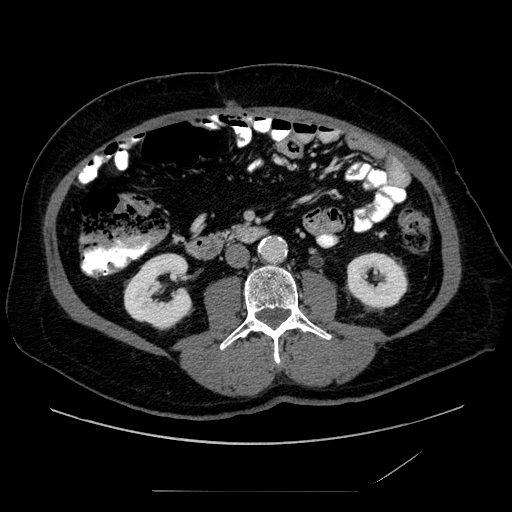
Picture 1: Contrast-enhanced CT, axial slice, soft-tissue window (W 400, L 90).
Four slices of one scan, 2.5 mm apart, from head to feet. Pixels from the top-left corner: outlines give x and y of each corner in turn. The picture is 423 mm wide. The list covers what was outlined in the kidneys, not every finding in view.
The picture shows the right kidney, 6.6 cm in long axis, about 175 HU; <outline>163 253 173 253 186 261 189 278 177 284 170 280 168 275 160 276 159 280 168 285 162 293 153 297 168 300 171 291 185 287 191 299 191 308 171 327 158 329 134 319 124 307 124 291 146 261</outline>. The left kidney is seen (5.4 × 4.6 cm, averaging 175 HU); <outline>371 252 386 254 398 261 405 271 408 282 407 290 398 302 391 306 376 308 366 305 353 297 349 290 347 268 350 261</outline>.
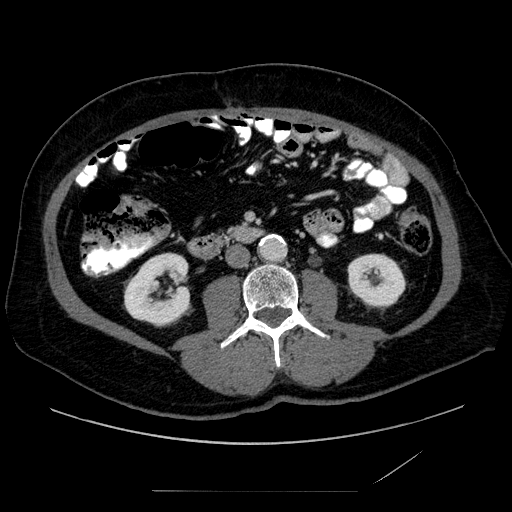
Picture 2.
Right kidney: 6.6 × 5.3 cm; <outline>172 252 181 255 188 264 188 278 184 284 189 288 190 307 180 319 164 326 133 318 124 306 126 285 144 261 153 256</outline>. The left kidney is seen (5.1 × 4.3 cm); <outline>376 253 395 261 405 281 405 289 398 300 388 306 376 307 365 304 350 290 348 266 351 261 362 255</outline>.
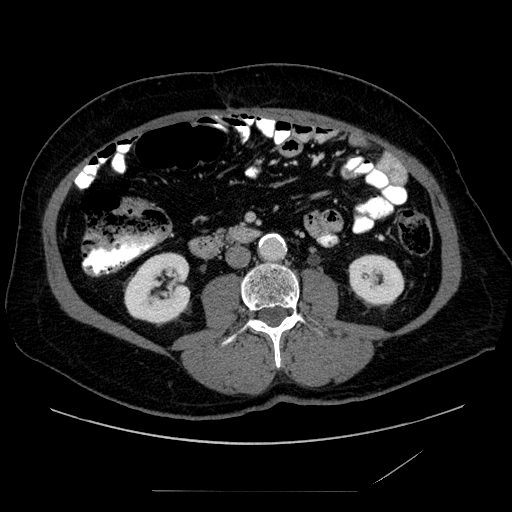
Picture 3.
The right kidney is seen (6.5 cm in long axis); <outline>164 252 181 255 189 268 184 283 190 292 186 310 175 319 162 324 134 318 125 306 124 292 139 267 153 255</outline>. Left kidney: 5.0 × 4.1 cm, averaging 175 HU; <outline>368 254 387 257 395 261 401 272 404 281 403 290 396 300 388 304 374 305 361 299 350 286 349 267 351 261</outline>.
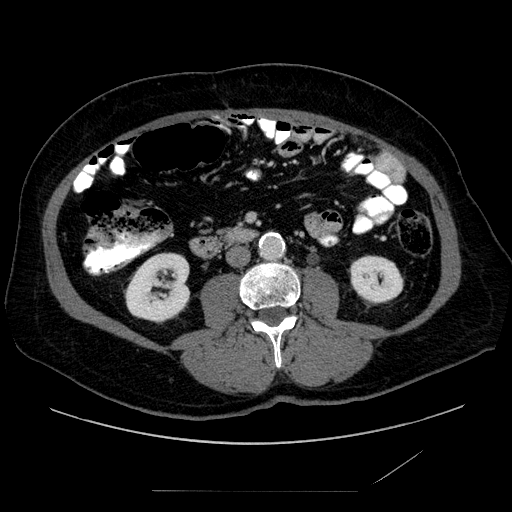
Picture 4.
The picture shows the right kidney, 6.4 cm in long axis; <outline>171 252 182 255 189 266 185 282 190 294 184 308 172 318 159 322 133 316 127 308 124 295 133 274 153 255</outline>. The left kidney is seen (4.8 cm in long axis, mean 180 HU); <outline>369 255 392 261 403 280 402 289 397 297 385 302 365 300 351 284 351 263</outline>.